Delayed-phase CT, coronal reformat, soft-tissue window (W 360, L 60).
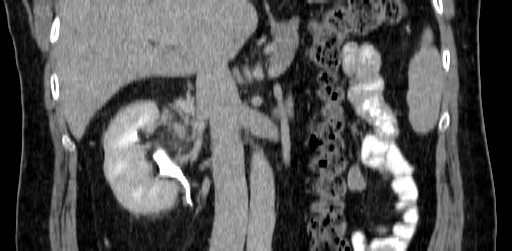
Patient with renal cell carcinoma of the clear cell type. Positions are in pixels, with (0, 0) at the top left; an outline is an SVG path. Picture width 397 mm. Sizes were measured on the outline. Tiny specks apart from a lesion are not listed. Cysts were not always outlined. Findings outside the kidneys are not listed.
| Finding | Details | Position |
|---|---|---|
| Right kidney | 102 mm in long axis | outline M179 97H191L193 112L185 124L186 149L191 158L182 168L190 184L185 195L179 193L176 205L159 215L132 214L119 204L104 176L102 139L108 123L118 110L135 100H154L163 114L175 116L179 109L172 104Z |
| Outer part of the region outlined for the mass in the right kidney (part 1 of 2) | – | outline M170 104L177 107L178 109V111L172 115H166L163 114L164 107Z |
| Outer part of the region outlined for the mass in the right kidney (part 2 of 2) | – | outline M174 123H177L181 126L182 129L179 137H173Z |